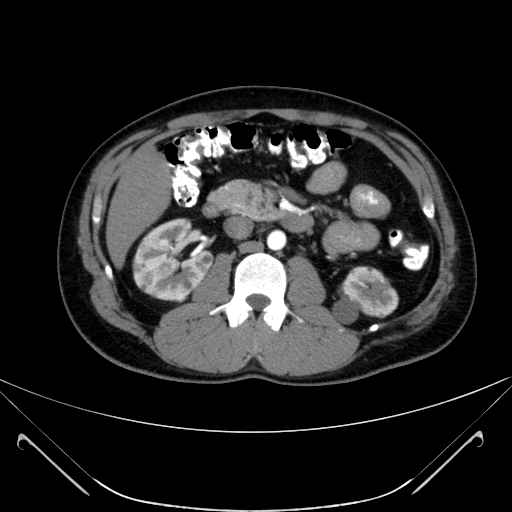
Picture 1: Arterial-phase CT, axial slice, soft-tissue window (W 350, L 50), mean of 3 thin slices.
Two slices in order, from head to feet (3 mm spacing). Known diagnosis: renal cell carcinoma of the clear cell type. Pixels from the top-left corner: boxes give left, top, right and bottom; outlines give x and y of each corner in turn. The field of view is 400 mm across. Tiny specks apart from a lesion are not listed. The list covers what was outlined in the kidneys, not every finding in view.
[{"finding": "right kidney", "details": "6.7 × 5.8 cm", "outline": "<outline>174 219 187 219 205 249 212 254 211 265 186 299 185 290 192 285 186 280 175 291 175 295 180 301 157 299 143 291 145 285 141 285 141 290 136 285 133 277 134 254 149 230</outline>"}, {"finding": "cyst in the middle part of the right kidney", "details": "0.7 cm in long axis", "box": "<box>204 255 211 262</box>"}, {"finding": "cyst in the lower pole of the left kidney", "details": "2.9 cm in long axis, mean 15 HU", "outline": "<outline>340 288 343 294 359 304 357 317 350 323 337 322 332 313 333 304 341 299 338 291</outline>"}, {"finding": "left kidney", "details": "4.7 cm in long axis", "outline": "<outline>366 266 370 272 373 268 388 279 397 297 396 307 382 317 365 314 357 301 343 294 341 286 353 268</outline>"}]
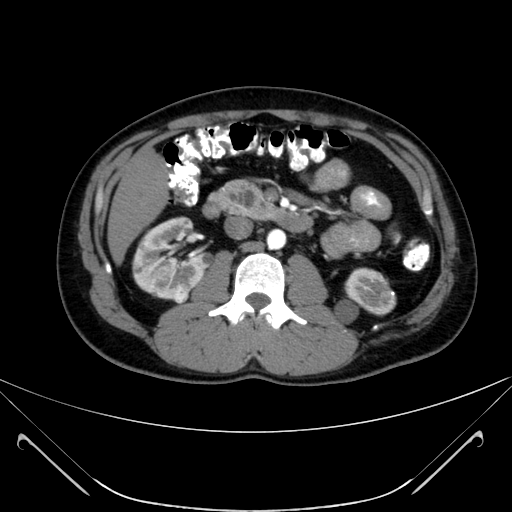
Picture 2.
[{"finding": "right kidney", "details": "6.8 × 5.9 cm", "outline": "<outline>182 216 191 221 199 238 181 247 178 251 183 252 179 257 184 259 187 252 202 247 206 252 202 261 208 265 188 296 188 283 175 288 173 299 177 302 155 297 137 286 133 277 133 257 148 229</outline>"}, {"finding": "cyst in the middle part of the right kidney", "details": "1.0 × 0.9 cm, mean 10 HU", "box": "<box>203 253 213 264</box>"}, {"finding": "cyst in the lower pole of the left kidney", "details": "2.0 × 1.9 cm, mean 15 HU", "outline": "<outline>340 300 351 300 358 306 358 313 356 317 349 323 343 323 338 321 335 316 334 308</outline>"}, {"finding": "left kidney", "details": "4.3 cm in long axis", "outline": "<outline>359 268 372 269 388 280 396 298 391 311 377 315 349 299 345 284 353 270</outline>"}]